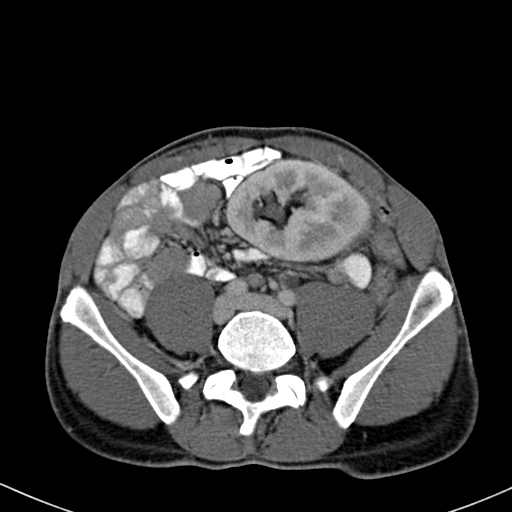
Picture 1: Axial slice of a contrast-enhanced CT, soft-tissue window (W 450, L 110).
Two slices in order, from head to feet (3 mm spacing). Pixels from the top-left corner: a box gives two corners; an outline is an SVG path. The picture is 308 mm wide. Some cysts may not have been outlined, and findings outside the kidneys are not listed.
[{"finding": "left kidney", "details": "88 × 62 mm, mean 140 HU", "outline": "M282 159H301L322 164L345 178L367 199L372 220L363 237L335 256L320 261H287L270 256L238 236L229 226L226 212L229 198L252 174Z"}]
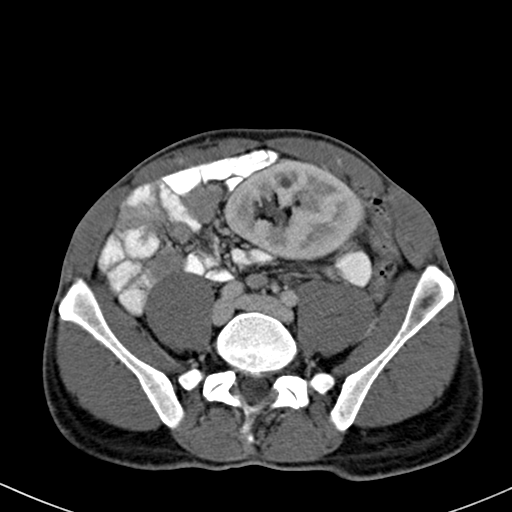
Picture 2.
[{"finding": "left renal cyst", "details": "8 × 7 mm, about 20 HU", "box": "x1=280 y1=177 x2=291 y2=187"}, {"finding": "left kidney", "details": "85 mm in long axis, averaging 145 HU", "outline": "M283 159H293L326 169L347 184L362 201L365 218L357 231L334 251L311 259L284 258L249 242L229 227L224 209L231 194L255 173Z"}]